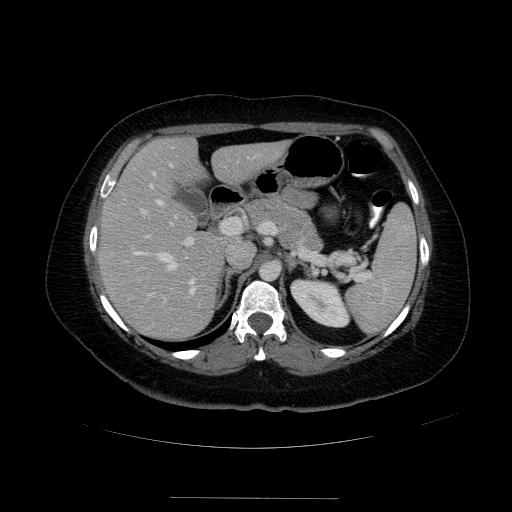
Axial slice of a contrast-enhanced CT, soft-tissue window (W 450, L 110).
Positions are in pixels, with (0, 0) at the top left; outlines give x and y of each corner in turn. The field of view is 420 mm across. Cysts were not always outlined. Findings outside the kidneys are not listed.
- Left kidney: 58 mm in long axis, averaging 200 HU; <outline>296 279 306 279 335 284 349 315 348 323 335 327 316 323 294 301 290 290 291 283</outline>